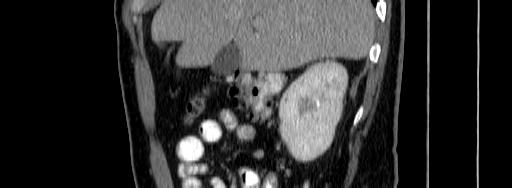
Contrast-enhanced CT, sagittal reformat, soft-tissue window.
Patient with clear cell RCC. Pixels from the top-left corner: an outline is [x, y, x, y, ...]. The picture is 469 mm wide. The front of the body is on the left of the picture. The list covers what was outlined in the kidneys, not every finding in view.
- Region outlined for the tumor in the middle part of the right kidney: outline [304, 96, 311, 98, 315, 101, 316, 107, 311, 111, 302, 111, 298, 105, 299, 98]
- Right kidney: 9.9 cm in long axis; outline [320, 60, 335, 60, 344, 66, 348, 77, 341, 116, 330, 147, 313, 160, 300, 162, 292, 156, 278, 129, 278, 106, 288, 84, 305, 68]